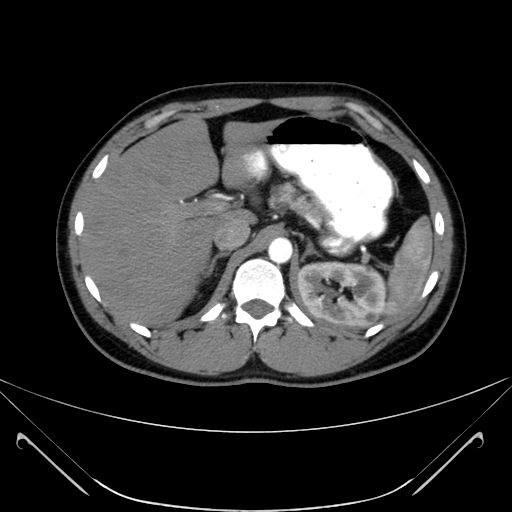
Picture 1: Axial slice of a contrast-enhanced CT (arterial phase), soft-tissue window, mean of 3 thin slices.
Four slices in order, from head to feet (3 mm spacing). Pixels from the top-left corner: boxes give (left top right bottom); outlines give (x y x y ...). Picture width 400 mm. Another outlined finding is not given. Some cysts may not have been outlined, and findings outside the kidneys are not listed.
FINDINGS:
1. The left kidney is seen (7.2 × 5.1 cm); outline (336 261 366 266 369 272 373 268 382 277 385 288 384 307 377 320 364 327 313 318 301 299 298 276 301 267 312 263).
2. The picture shows a cyst in the upper pole of the left kidney, 0.9 cm in long axis; box (365 313 375 322).
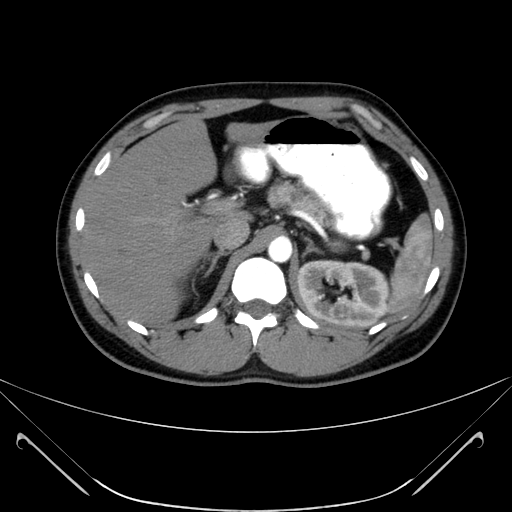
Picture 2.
FINDINGS: The picture shows the left kidney, 7.6 × 5.4 cm; outline (315 260 358 262 371 266 384 275 387 282 386 312 376 323 366 327 330 323 313 317 305 309 299 292 298 276 301 266).
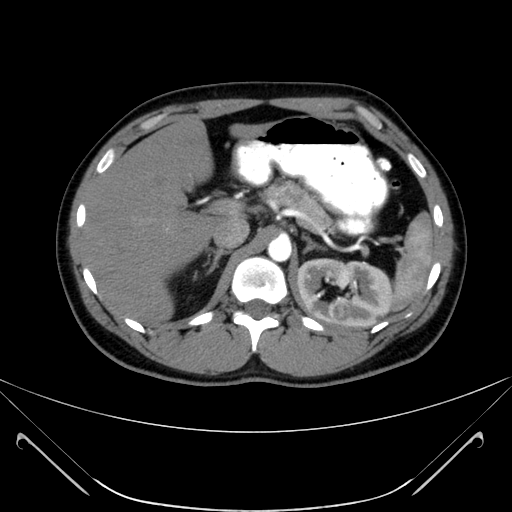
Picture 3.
FINDINGS: The left kidney is seen (7.8 × 5.4 cm); outline (329 258 346 263 360 261 381 270 388 276 392 296 388 312 383 317 376 316 376 322 367 327 327 323 305 311 299 292 298 273 301 265 312 259).
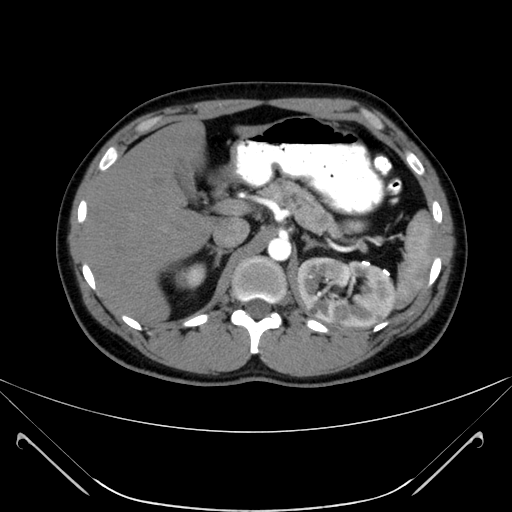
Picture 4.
FINDINGS:
1. The right kidney is seen (2.6 cm in long axis); outline (196 263 204 264 204 279 197 287 183 287 176 281 176 271).
2. The picture shows the left kidney, 8.0 × 5.6 cm; outline (313 257 328 257 344 263 366 261 386 271 395 293 391 311 385 318 367 327 327 323 307 314 298 285 301 263).